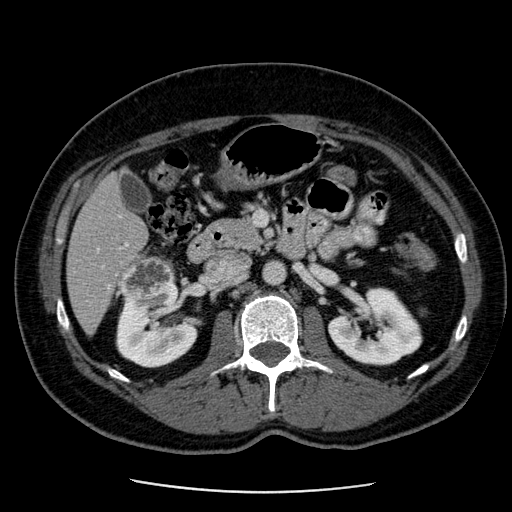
Picture 1: Contrast-enhanced CT, axial slice, soft-tissue window (W 450, L 110).
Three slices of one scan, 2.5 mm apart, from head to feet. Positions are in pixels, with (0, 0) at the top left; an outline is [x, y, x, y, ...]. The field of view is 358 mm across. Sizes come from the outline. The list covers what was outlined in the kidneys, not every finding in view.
- Tumor in the right kidney: 4.1 × 3.0 cm; outline [156, 256, 171, 263, 174, 279, 167, 290, 147, 300, 132, 300, 125, 297, 118, 284, 122, 271, 139, 258]
- Right kidney: 6.5 × 5.7 cm; outline [174, 280, 179, 290, 185, 296, 179, 310, 193, 317, 197, 332, 195, 341, 186, 354, 171, 363, 157, 367, 137, 365, 123, 358, 116, 345, 122, 295, 132, 301, 148, 301, 165, 292]
- Left kidney: 6.7 cm in long axis; outline [379, 287, 396, 294, 417, 323, 422, 338, 414, 352, 385, 365, 358, 362, 338, 348, 328, 330, 331, 319, 343, 312, 353, 311, 368, 290]
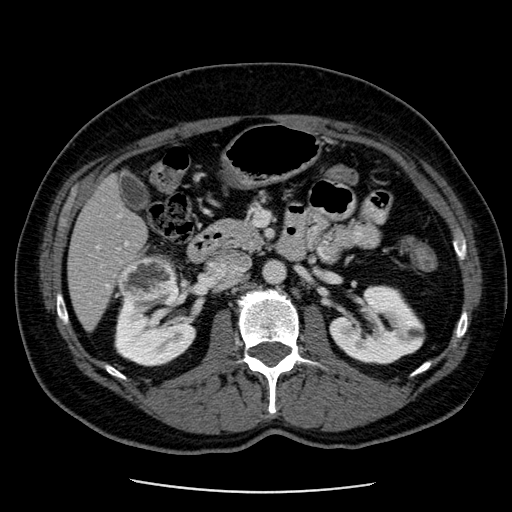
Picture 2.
- Tumor in the right kidney: 4.2 cm in long axis; outline [158, 255, 170, 262, 175, 273, 172, 292, 154, 300, 133, 301, 118, 289, 120, 271, 138, 258]
- Right kidney: 6.8 × 6.0 cm; outline [176, 277, 186, 296, 177, 308, 185, 309, 191, 315, 195, 330, 191, 345, 170, 362, 156, 366, 139, 365, 121, 356, 115, 348, 115, 333, 122, 304, 121, 294, 132, 302, 158, 300, 172, 292]
- Left kidney: 6.8 cm in long axis; outline [375, 285, 395, 288, 424, 327, 424, 330, 416, 327, 407, 330, 411, 339, 425, 336, 419, 349, 385, 364, 363, 362, 347, 354, 332, 338, 329, 329, 330, 322, 347, 311, 352, 313, 366, 333, 372, 334, 377, 326, 360, 312, 358, 302, 367, 287]
- Left renal cyst: 1.2 cm in long axis; outline [410, 328, 417, 328, 424, 331, 424, 336, 411, 338, 408, 335, 408, 330]
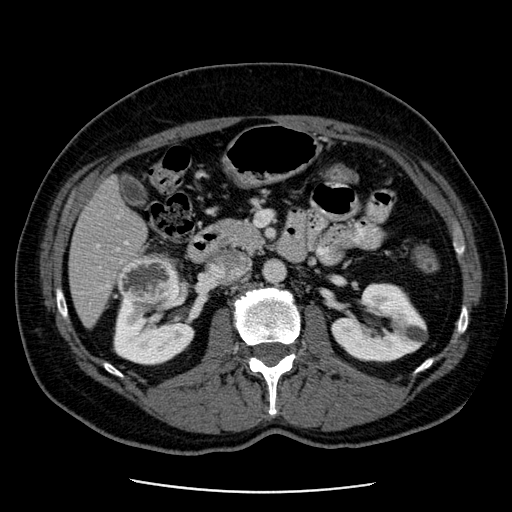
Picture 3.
- Tumor in the right kidney: 4.4 × 3.5 cm; outline [153, 253, 171, 260, 177, 273, 177, 287, 173, 296, 150, 304, 131, 301, 119, 293, 118, 273, 134, 258]
- Right kidney: 6.9 × 6.0 cm; outline [178, 278, 179, 285, 186, 293, 182, 306, 189, 310, 190, 325, 194, 331, 187, 348, 166, 362, 155, 365, 134, 363, 118, 355, 113, 342, 120, 294, 131, 302, 157, 304, 175, 294]
- Left kidney: outline [384, 283, 400, 288, 426, 326, 426, 329, 415, 324, 405, 327, 405, 337, 423, 343, 413, 352, 389, 362, 360, 359, 347, 353, 331, 332, 332, 323, 346, 311, 372, 329, 390, 329, 388, 320, 366, 311, 359, 303, 365, 287, 370, 284]
- Left renal cyst: 1.8 × 1.1 cm; outline [411, 325, 421, 327, 426, 330, 427, 339, 423, 342, 409, 339, 404, 334, 405, 327]
The tumor in the right kidney proved to be renal cell carcinoma of the clear cell type.